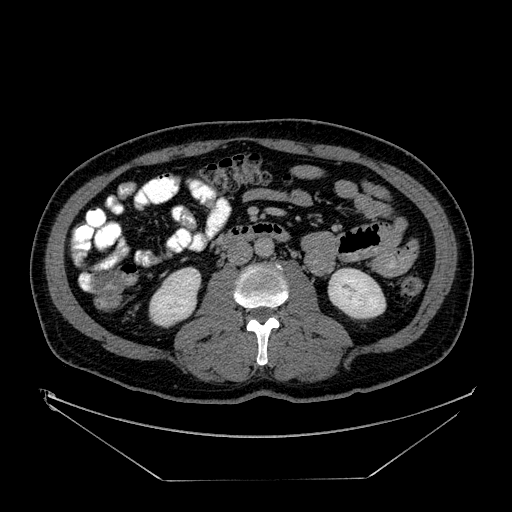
Picture 1: Axial slice of a contrast-enhanced CT, soft-tissue window.
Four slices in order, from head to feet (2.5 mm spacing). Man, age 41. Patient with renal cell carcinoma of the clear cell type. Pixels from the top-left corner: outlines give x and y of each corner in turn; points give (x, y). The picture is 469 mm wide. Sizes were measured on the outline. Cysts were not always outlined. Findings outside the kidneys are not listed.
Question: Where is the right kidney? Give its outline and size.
Answer: <outline>191 267 197 269 201 275 201 282 196 293 196 305 191 315 169 327 153 323 149 315 150 301 165 278 179 269</outline>, 64 mm in long axis.
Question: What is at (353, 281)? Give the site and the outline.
Answer: Left kidney, 59 × 42 mm; <outline>343 268 359 269 369 274 381 288 386 301 384 311 367 319 355 319 348 316 329 299 328 283 331 276</outline>.
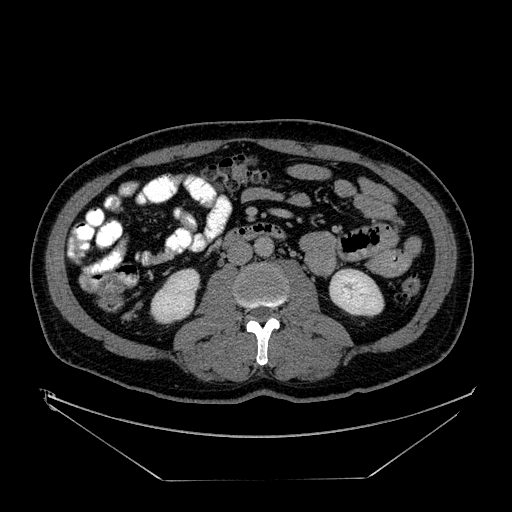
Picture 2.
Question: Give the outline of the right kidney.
Answer: <outline>181 269 195 269 200 279 191 312 173 323 157 323 151 313 153 296 170 275</outline>, 61 × 37 mm.
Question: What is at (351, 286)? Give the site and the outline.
Answer: Left kidney, 57 × 40 mm; <outline>340 269 356 269 368 274 377 284 383 297 384 305 381 313 370 317 356 316 337 306 331 300 328 290 333 274</outline>.
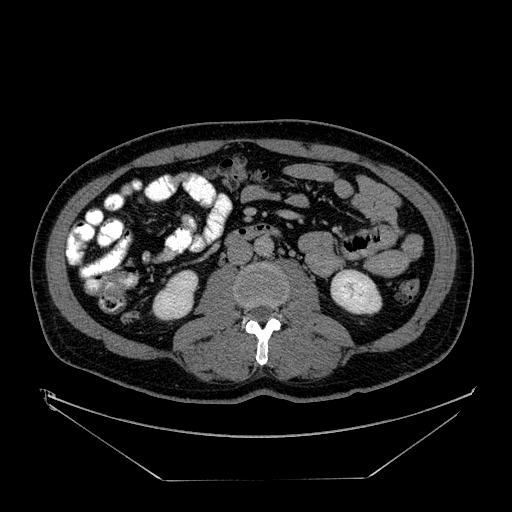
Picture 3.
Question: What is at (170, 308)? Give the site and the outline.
Answer: Right kidney, 56 × 33 mm; <outline>188 269 196 272 198 280 191 311 181 318 168 321 156 318 152 310 153 300 174 274</outline>.
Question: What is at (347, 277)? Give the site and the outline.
Answer: Left kidney, 54 mm in long axis; <outline>343 269 354 269 368 275 375 283 381 296 381 309 376 313 357 314 342 309 333 300 330 293 331 282 335 274</outline>.
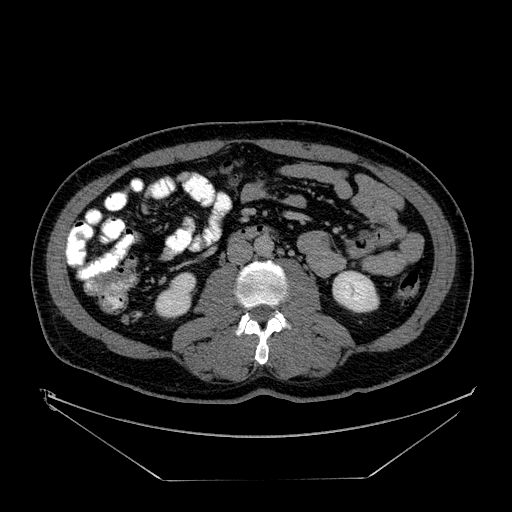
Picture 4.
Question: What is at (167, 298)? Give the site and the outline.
Answer: Right kidney, 50 mm in long axis; <outline>185 272 193 274 196 281 191 292 191 304 187 312 173 318 164 318 156 313 155 304 157 296 169 286 171 280 179 274</outline>.
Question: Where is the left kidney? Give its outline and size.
Answer: <outline>346 270 353 270 368 276 375 287 379 298 377 309 357 313 337 303 333 297 332 290 333 280 337 274</outline>, 49 × 36 mm.